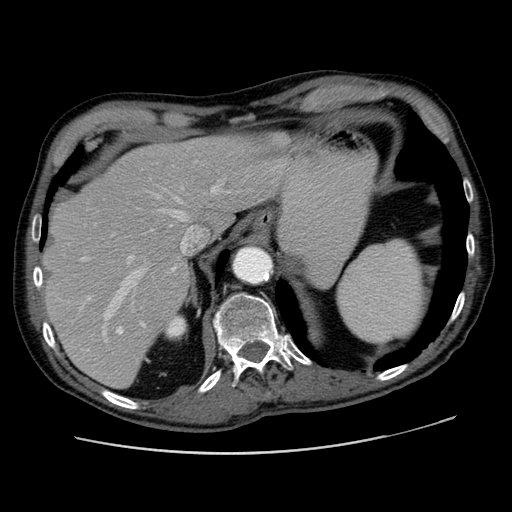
Picture 1: Axial slice of a contrast-enhanced CT, soft-tissue window.
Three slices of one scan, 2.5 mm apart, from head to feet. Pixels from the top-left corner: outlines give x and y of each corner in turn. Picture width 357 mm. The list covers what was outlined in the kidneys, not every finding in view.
- Right kidney: 20 × 14 mm; <outline>181 314 184 315 186 319 187 331 181 338 175 340 170 340 166 338 165 330 170 319 174 316</outline>
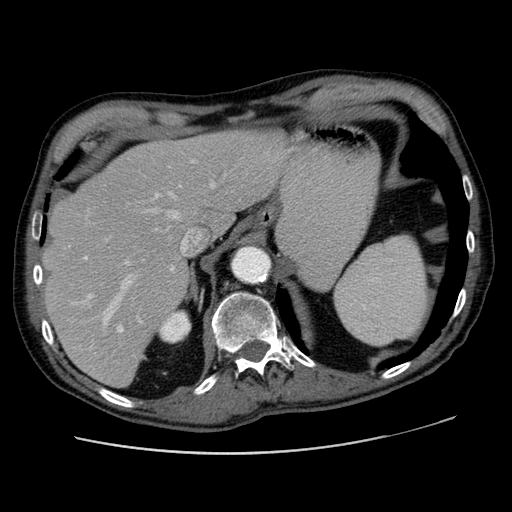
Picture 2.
- Right kidney: 27 × 19 mm; <outline>180 310 185 310 188 315 190 323 190 329 187 337 181 341 173 343 168 343 161 341 159 338 158 333 160 327 164 322 165 320 171 313</outline>
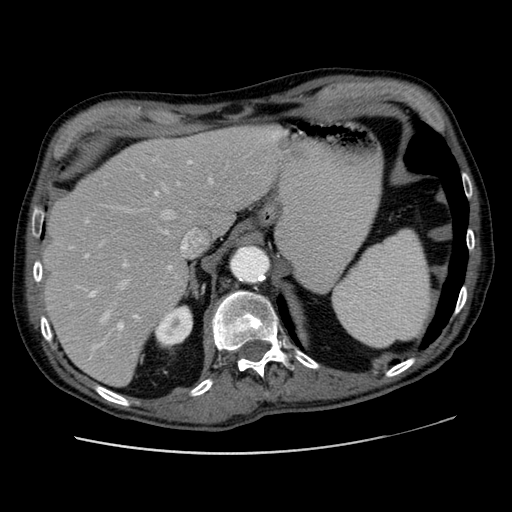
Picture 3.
- Right kidney: 35 × 23 mm; <outline>180 305 187 305 193 317 193 325 189 336 180 343 168 347 159 346 156 341 154 332 160 320 174 308</outline>